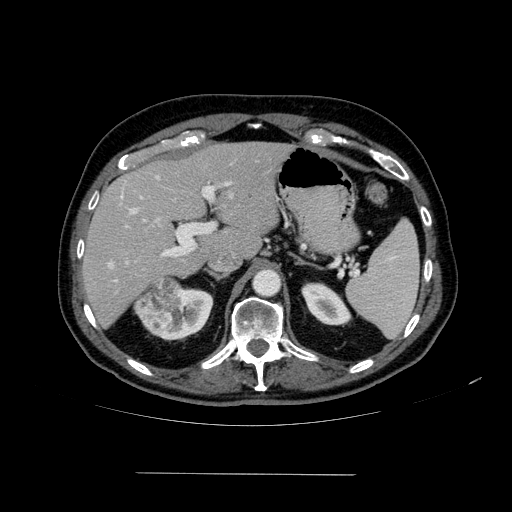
Picture 1: Axial slice of a contrast-enhanced CT, soft-tissue window.
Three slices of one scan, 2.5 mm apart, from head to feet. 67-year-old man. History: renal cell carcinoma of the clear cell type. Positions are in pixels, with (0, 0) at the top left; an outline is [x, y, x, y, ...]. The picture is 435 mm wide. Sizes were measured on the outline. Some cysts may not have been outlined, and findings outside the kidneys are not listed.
The picture shows a tumor in the right kidney, 50 mm in long axis; outline [169, 276, 175, 278, 180, 286, 178, 299, 169, 327, 156, 333, 143, 325, 133, 310, 133, 304, 155, 279]. Right kidney: outline [181, 287, 203, 290, 211, 296, 212, 307, 205, 325, 198, 332, 172, 340, 150, 334, 149, 331, 159, 334, 169, 327]. The picture shows the left kidney, 49 × 28 mm; outline [308, 283, 321, 283, 327, 286, 342, 299, 350, 313, 350, 320, 336, 325, 318, 320, 309, 310, 302, 294, 302, 288].
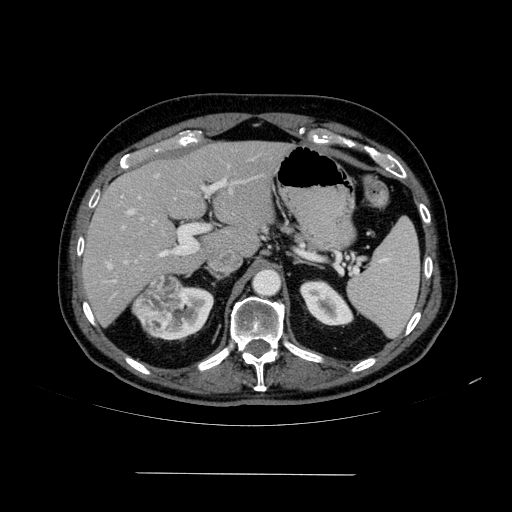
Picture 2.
A tumor in the right kidney is seen (54 × 38 mm); outline [173, 275, 182, 284, 180, 303, 169, 327, 157, 335, 147, 333, 132, 313, 132, 302, 155, 276]. The picture shows the right kidney, outline [183, 285, 207, 290, 214, 301, 207, 320, 197, 332, 172, 340, 147, 334, 157, 336, 169, 327, 181, 303]. Left kidney: 53 × 29 mm; outline [310, 281, 327, 283, 350, 309, 352, 320, 338, 325, 329, 325, 317, 320, 305, 304, 300, 291, 301, 285].
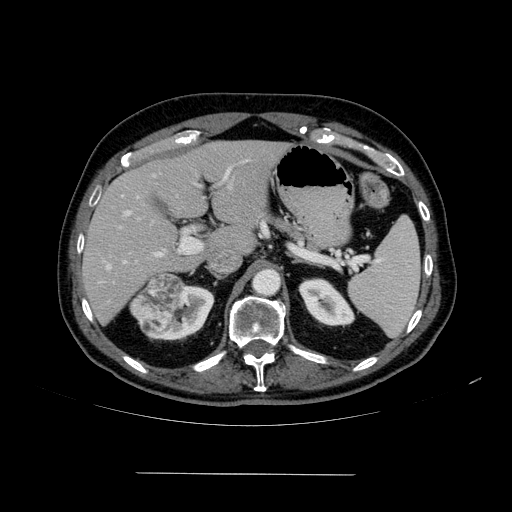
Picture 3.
Tumor in the right kidney: 57 mm in long axis; outline [167, 273, 176, 275, 184, 285, 180, 304, 169, 326, 157, 335, 143, 332, 129, 309, 129, 302, 152, 276]. The right kidney is seen; outline [185, 284, 199, 286, 213, 294, 214, 302, 207, 318, 194, 333, 174, 340, 148, 337, 144, 333, 157, 336, 169, 327, 181, 304]. Left kidney: 55 mm in long axis; outline [312, 279, 327, 281, 349, 305, 354, 316, 353, 321, 342, 325, 329, 325, 317, 320, 308, 311, 299, 292, 300, 283].